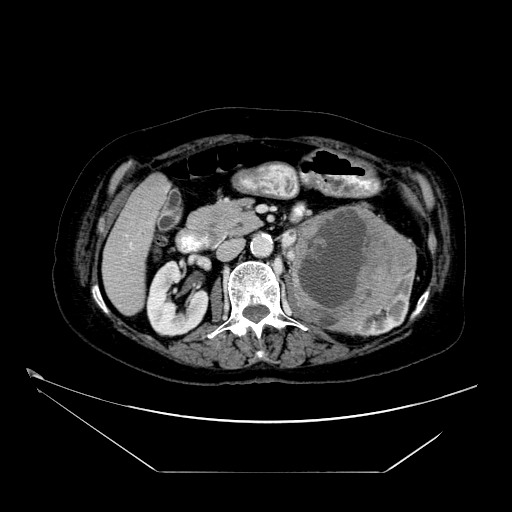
Axial slice of a contrast-enhanced CT, soft-tissue window (W 300, L 70).
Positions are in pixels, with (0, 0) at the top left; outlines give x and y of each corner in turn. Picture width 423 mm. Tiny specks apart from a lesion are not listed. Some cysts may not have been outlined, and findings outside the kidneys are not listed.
The picture shows the right kidney, 6.2 × 5.0 cm; <outline>169 261 176 261 182 273 182 279 173 284 169 294 177 311 184 310 190 290 179 293 188 279 206 291 208 299 201 321 186 332 163 335 153 329 146 308 153 278</outline>. Region outlined for the mass in the left kidney: <outline>361 203 411 242 416 262 413 274 403 283 389 309 373 317 363 331 351 334 322 328 299 317 293 294 291 253 299 239 302 222 320 212</outline>. The left kidney is seen; <outline>413 275 408 311 403 322 378 335 360 334 373 317 389 309 403 283</outline>.
Pathology of the mass in the left kidney: clear cell renal cell carcinoma.